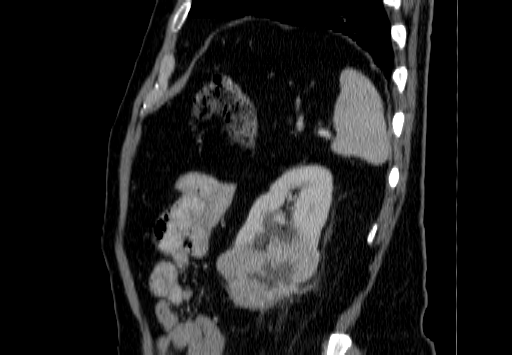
TECHNIQUE: Venous-phase CT, sagittal reformat, soft-tissue window.
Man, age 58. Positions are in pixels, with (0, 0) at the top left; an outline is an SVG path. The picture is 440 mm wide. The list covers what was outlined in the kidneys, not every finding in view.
FINDINGS:
1. The picture shows a tumor in the left kidney, 90 × 66 mm; outline M257 233H269V240L273 242L297 239L318 251L316 272L305 283L304 293H295L266 310H251L235 304L216 268V259L220 253L236 244H251Z.
2. The picture shows the left kidney, 106 × 66 mm; outline M314 163L329 169L332 176V203L320 230L317 249L297 238L272 241L268 232H256L251 243H234L233 246L238 230L254 201L268 191L271 183L287 169Z.
IMPRESSION: Tissue diagnosis of the tumor in the left kidney: clear cell renal cell carcinoma.